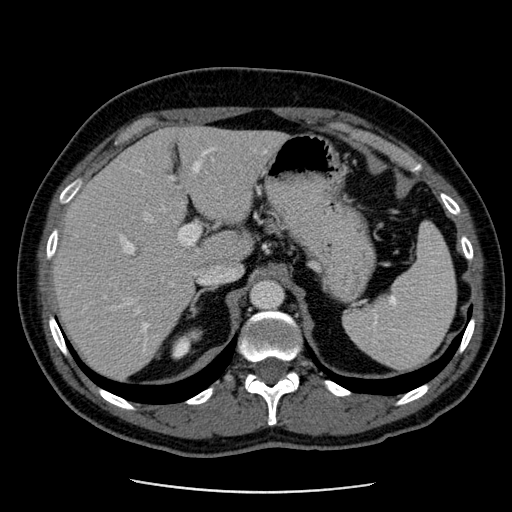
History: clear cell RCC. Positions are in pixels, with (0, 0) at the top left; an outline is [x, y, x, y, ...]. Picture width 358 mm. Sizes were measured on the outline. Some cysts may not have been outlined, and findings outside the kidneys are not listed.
Right kidney: outline [192, 328, 202, 329, 201, 338, 192, 343, 186, 355, 177, 359, 172, 358, 172, 344, 178, 336].
Axial slice of a contrast-enhanced CT, soft-tissue window (W 450, L 110).